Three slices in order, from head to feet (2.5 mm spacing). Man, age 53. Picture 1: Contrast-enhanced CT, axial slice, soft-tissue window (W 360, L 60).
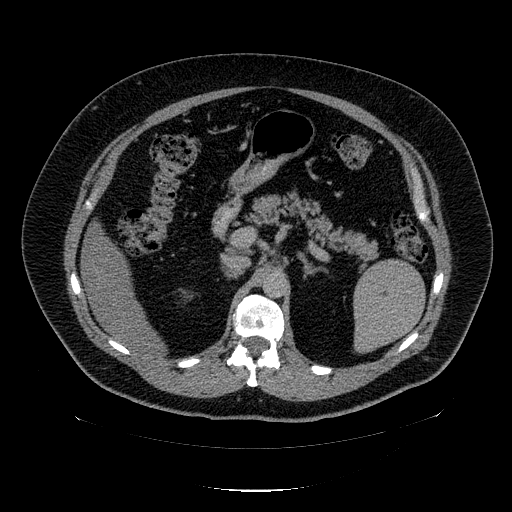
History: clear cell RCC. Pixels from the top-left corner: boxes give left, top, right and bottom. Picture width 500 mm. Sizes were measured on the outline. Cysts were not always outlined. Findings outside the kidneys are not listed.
[{"finding": "right kidney", "box": "<box>182 290 192 297</box>"}]
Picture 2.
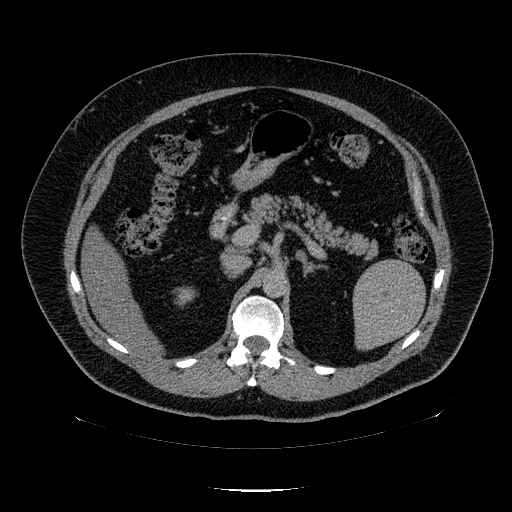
[{"finding": "right kidney", "details": "23 × 17 mm, averaging 45 HU", "box": "<box>174 287 195 306</box>"}]
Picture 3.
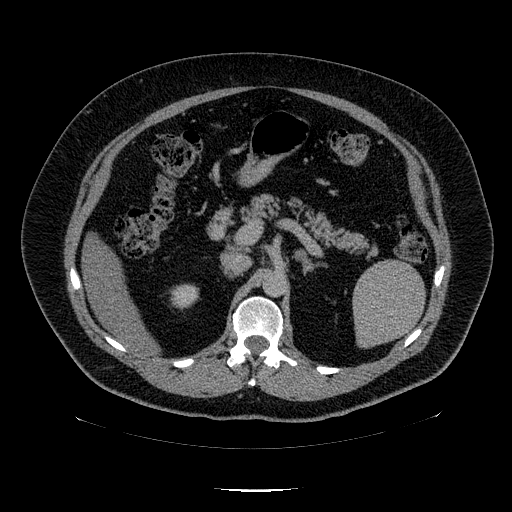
[{"finding": "right kidney", "details": "32 × 25 mm, mean 80 HU", "box": "<box>169 284 199 309</box>"}]